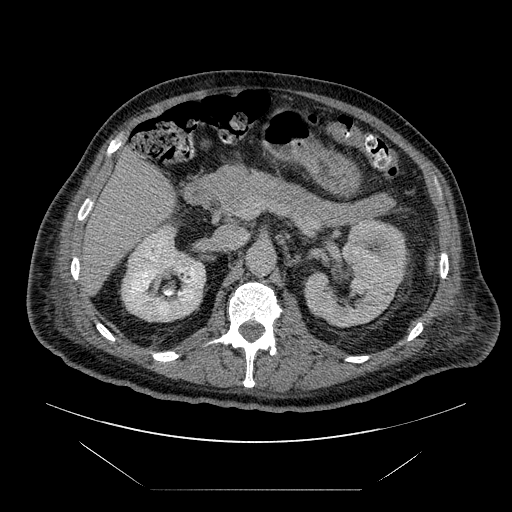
Picture 1: Contrast-enhanced CT, axial slice, soft-tissue window (W 360, L 60).
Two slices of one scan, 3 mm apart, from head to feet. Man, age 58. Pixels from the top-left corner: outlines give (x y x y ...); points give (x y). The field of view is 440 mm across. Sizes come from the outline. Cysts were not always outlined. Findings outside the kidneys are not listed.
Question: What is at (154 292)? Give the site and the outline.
Answer: Right kidney, 8.7 cm in long axis; outline (170 224 176 229 175 247 200 259 204 265 206 279 202 301 196 311 183 318 169 322 149 322 127 312 120 297 121 281 127 259 137 244 162 225).
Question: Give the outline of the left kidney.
Answer: Outline (364 220 377 220 394 225 404 236 407 264 403 279 387 308 366 323 343 327 331 325 325 319 313 315 306 304 304 293 306 279 312 273 319 271 325 273 329 284 338 296 345 298 348 294 349 282 347 279 342 281 336 280 333 274 333 266 351 227), 10.5 × 6.5 cm, about 90 HU.
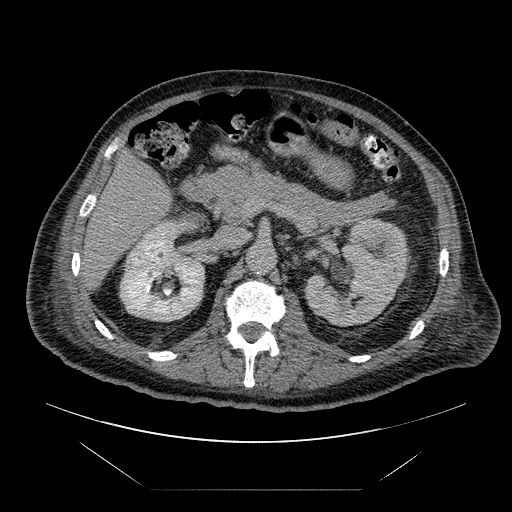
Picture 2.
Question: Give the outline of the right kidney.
Answer: Outline (168 220 180 235 175 240 175 245 187 244 204 267 202 300 195 310 180 319 162 322 138 318 127 313 120 301 119 285 127 253 143 233), 8.9 cm in long axis.
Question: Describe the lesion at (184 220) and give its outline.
Answer: Edge of the right renal mass, 3.4 cm in long axis; outline (191 210 199 212 205 216 206 220 203 225 208 226 208 229 202 231 198 229 195 233 190 234 187 233 178 234 175 229 174 224 170 221 177 218 181 215 182 212 188 212).
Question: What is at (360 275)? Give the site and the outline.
Answer: Left kidney, 10.5 × 6.5 cm, mean 90 HU; outline (368 218 378 218 394 223 403 230 406 237 409 258 405 277 385 309 365 323 345 326 333 325 314 314 306 301 304 291 306 281 312 275 320 273 336 290 347 291 348 285 339 283 335 277 333 265 338 261 343 266 346 264 339 252 347 242 354 223).